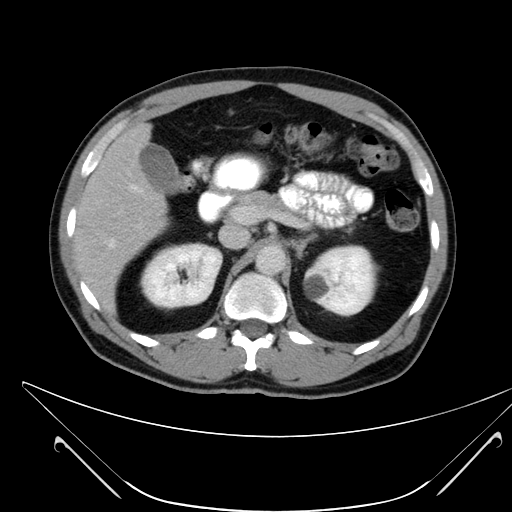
Picture 1: Contrast-enhanced CT (venous phase), axial slice, soft-tissue window.
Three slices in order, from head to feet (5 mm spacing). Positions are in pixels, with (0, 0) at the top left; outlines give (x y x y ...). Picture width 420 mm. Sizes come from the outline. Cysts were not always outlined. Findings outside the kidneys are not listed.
The picture shows the right kidney, 7.3 × 5.5 cm; outline (200 242 221 251 222 262 213 289 203 302 166 309 150 303 142 293 141 274 155 251 172 244). Cyst in the upper pole of the left kidney: 2.3 × 2.1 cm; outline (317 273 324 276 329 289 323 296 312 300 307 298 304 292 304 280 308 276). The left kidney is seen (6.2 × 5.9 cm); outline (355 244 367 248 378 265 378 284 372 300 356 314 344 316 326 310 314 301 327 293 329 289 324 276 316 272 304 278 304 274 322 252 336 246).
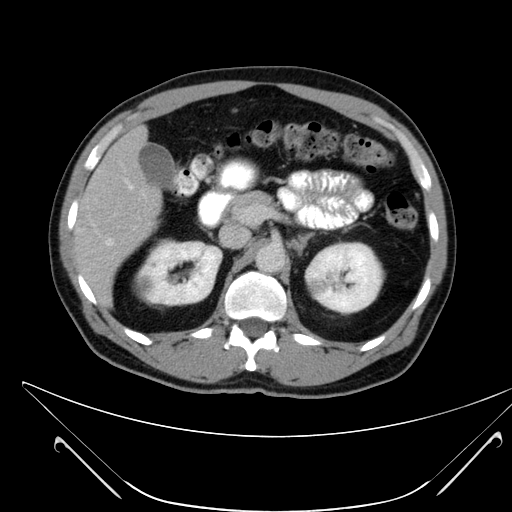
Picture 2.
A right renal cyst is seen (2.1 × 1.7 cm); outline (136 275 148 276 153 283 150 291 145 294 143 299 138 297 134 292 134 279). The right kidney is seen (7.7 × 6.1 cm); outline (158 240 199 240 218 246 222 252 222 259 213 288 207 297 197 303 172 306 151 304 142 300 154 283 146 274 135 275). A cyst in the upper pole of the left kidney is seen (1.7 × 1.4 cm); outline (314 279 320 279 325 282 326 289 322 293 311 295 307 289 307 283). The left kidney is seen (6.7 × 6.0 cm); outline (338 242 360 242 366 244 374 251 385 274 375 301 350 314 340 314 327 309 312 297 325 292 327 285 324 280 314 278 306 284 304 279 305 269 317 252).
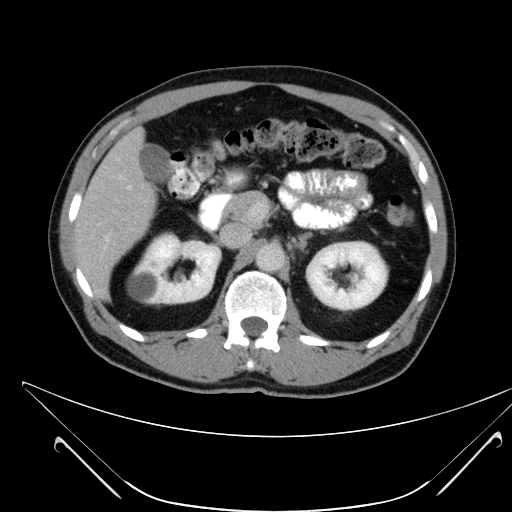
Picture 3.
The picture shows a right renal cyst, 2.7 cm in long axis; outline (132 272 151 272 156 278 157 283 154 295 144 302 134 300 127 291 126 284). The picture shows the right kidney, 7.7 cm in long axis; outline (169 231 182 241 197 239 219 247 221 259 207 295 188 303 143 303 155 295 157 278 151 271 133 271 155 236). The picture shows the left kidney, 7.0 × 5.9 cm; outline (363 240 376 246 388 265 386 285 371 303 356 310 341 311 328 307 315 298 305 279 308 263 316 251 331 243).